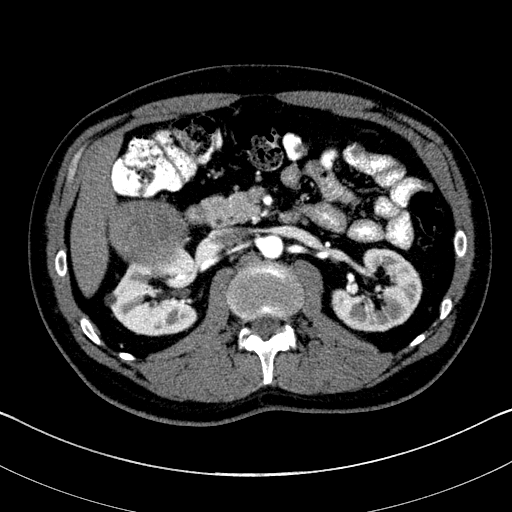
Axial slice of a contrast-enhanced CT (arterial phase), soft-tissue window (W 300, L 70).
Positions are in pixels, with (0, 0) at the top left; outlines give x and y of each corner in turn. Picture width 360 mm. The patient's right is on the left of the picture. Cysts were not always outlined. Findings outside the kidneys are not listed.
| Finding | Details | Position |
|---|---|---|
| Tumor in the right kidney | 57 × 48 mm, about 60 HU | <outline>133 200 161 200 173 205 188 224 186 242 170 262 162 265 145 266 127 261 114 250 109 235 110 216 119 203</outline> |
| Right kidney | 70 × 61 mm | <outline>183 247 193 258 197 268 197 274 188 287 190 305 196 314 195 321 187 329 171 334 147 335 130 331 115 317 110 306 116 301 117 296 112 292 129 263 145 267 162 266 170 262</outline> |
| Left kidney | – | <outline>373 248 393 251 410 262 421 285 419 300 409 317 384 331 355 329 336 315 332 304 333 293 339 289 370 301 376 309 380 308 383 290 392 283 382 268 370 270 365 266 365 254</outline> |
The tumor in the right kidney proved to be chromophobe renal cell carcinoma.